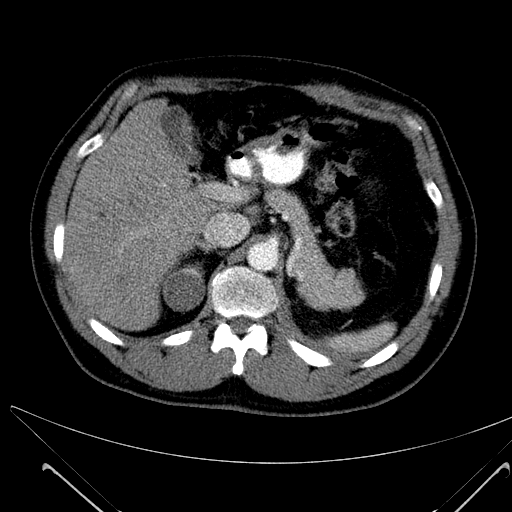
Picture 1: Axial slice of a contrast-enhanced CT, soft-tissue window (W 300, L 70).
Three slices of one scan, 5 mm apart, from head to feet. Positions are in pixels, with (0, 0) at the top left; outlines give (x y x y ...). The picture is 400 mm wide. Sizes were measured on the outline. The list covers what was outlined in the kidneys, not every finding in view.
Right kidney: outline (193 264 199 266 202 275 188 269 178 270 181 267).
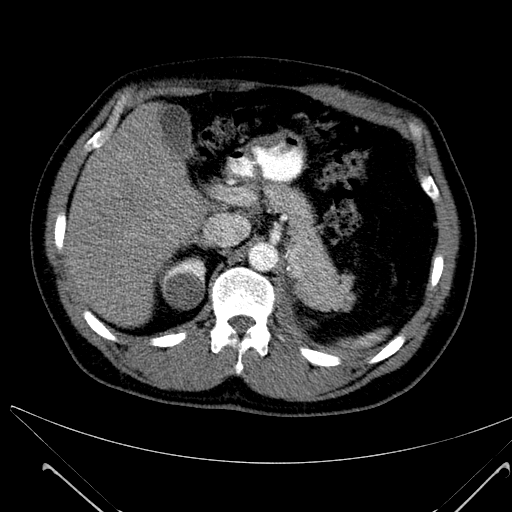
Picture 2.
The right kidney is seen; outline (197 256 202 258 205 269 204 281 192 271 180 271 165 279 162 292 159 283 165 269 185 257).
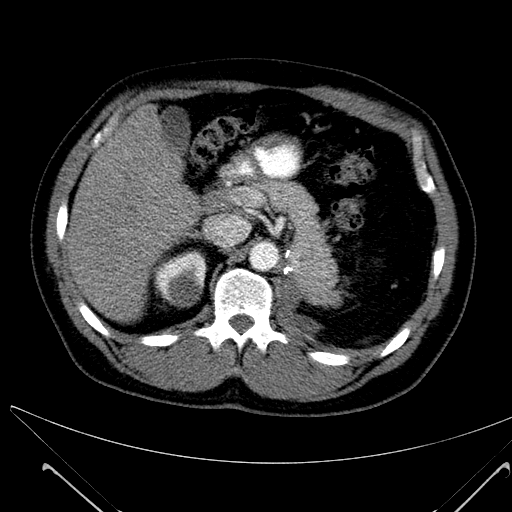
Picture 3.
The right kidney is seen; outline (194 250 201 252 204 256 206 268 204 286 194 274 181 272 172 276 167 282 166 295 170 304 163 300 158 295 154 284 154 275 157 266 181 252).